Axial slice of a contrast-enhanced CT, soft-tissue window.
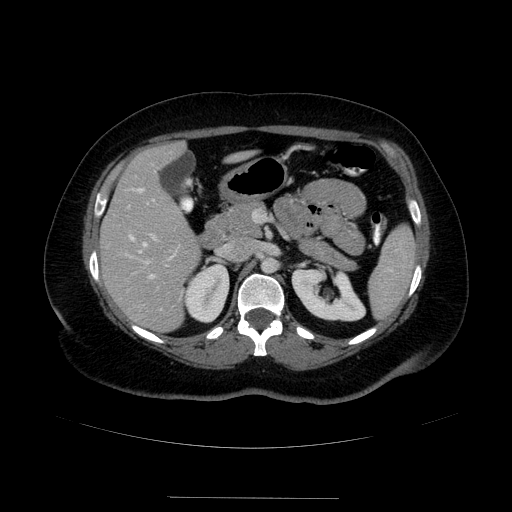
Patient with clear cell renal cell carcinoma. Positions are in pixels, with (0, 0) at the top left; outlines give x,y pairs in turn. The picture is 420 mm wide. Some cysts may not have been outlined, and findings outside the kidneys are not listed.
The right kidney is seen (5.1 × 3.5 cm); outline (221,264,226,267,229,276,229,290,225,302,216,319,209,322,198,321,187,311,185,293,187,283,203,268). The picture shows the left kidney, 6.9 cm in long axis; outline (294,271,325,271,326,277,320,283,319,293,324,293,327,288,331,291,332,299,339,292,331,274,345,273,365,307,365,315,357,320,329,320,312,314,294,291,292,276).